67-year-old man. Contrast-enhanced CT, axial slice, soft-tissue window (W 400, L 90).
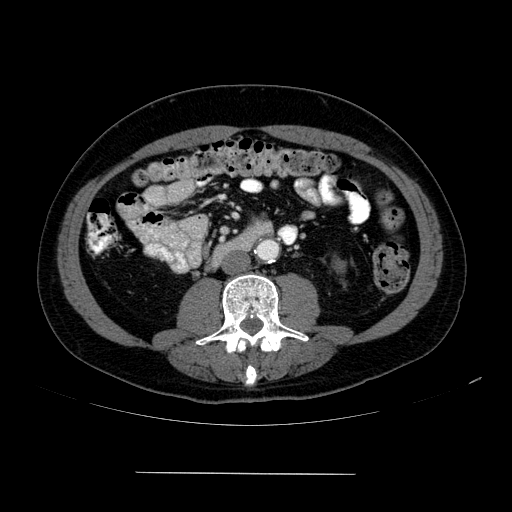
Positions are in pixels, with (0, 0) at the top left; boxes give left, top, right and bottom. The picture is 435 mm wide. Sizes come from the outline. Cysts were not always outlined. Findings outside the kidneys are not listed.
Left kidney: 7 × 5 mm; <box>335 264 341 270</box>.